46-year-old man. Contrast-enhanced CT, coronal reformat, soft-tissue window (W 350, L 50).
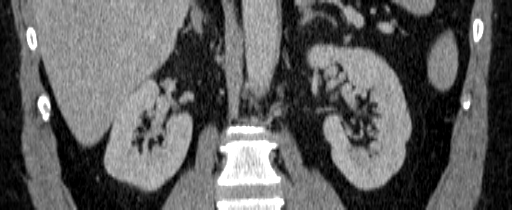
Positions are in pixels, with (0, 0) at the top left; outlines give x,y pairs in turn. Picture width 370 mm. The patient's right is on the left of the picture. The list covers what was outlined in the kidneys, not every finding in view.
FINDINGS:
1. The right kidney is seen (83 mm in long axis, averaging 95 HU); outline (148,80,154,80,163,94,165,89,160,84,170,80,173,89,170,95,176,109,186,111,191,117,191,137,184,159,175,173,158,189,142,190,119,181,108,172,104,164,107,144,116,113,130,94).
2. The left kidney is seen (about 95 HU); outline (315,44,359,47,371,50,385,61,399,80,409,113,411,131,405,144,405,155,401,167,384,184,373,190,358,189,333,162,331,144,325,137,323,125,326,116,332,113,341,119,353,145,366,148,374,139,376,130,375,120,378,114,375,105,370,101,368,94,357,91,354,104,347,102,344,96,344,89,350,83,338,64,332,74,327,69,317,70,309,65,307,55).